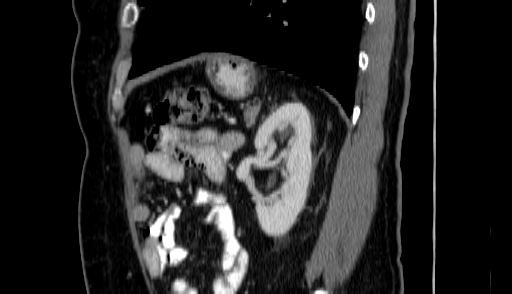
Contrast-enhanced CT, sagittal reformat, soft-tissue window.
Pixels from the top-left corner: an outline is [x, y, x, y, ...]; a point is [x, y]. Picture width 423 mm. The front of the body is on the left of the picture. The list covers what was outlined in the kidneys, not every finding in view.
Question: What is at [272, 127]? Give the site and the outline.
Answer: Left kidney, 115 × 49 mm; outline [299, 100, 310, 114, 311, 171, 307, 195, 303, 208, 290, 229, 281, 235, 268, 235, 261, 229, 256, 203, 275, 190, 283, 179, 279, 170, 276, 169, 275, 181, 271, 187, 268, 186, 274, 170, 265, 169, 260, 165, 257, 159, 254, 137, 264, 118, 282, 103].